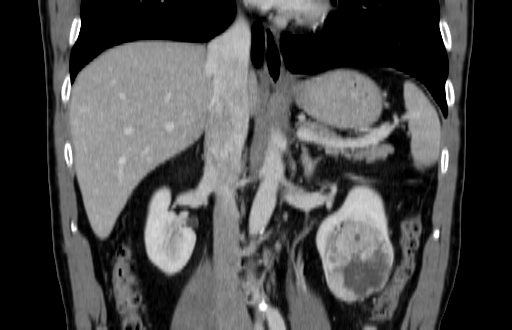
TECHNIQUE: Contrast-enhanced CT, coronal reformat, soft-tissue window.
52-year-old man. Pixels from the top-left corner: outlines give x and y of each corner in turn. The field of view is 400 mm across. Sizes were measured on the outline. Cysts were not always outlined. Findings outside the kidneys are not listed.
FINDINGS:
1. The picture shows the right kidney, 70 × 41 mm; <outline>164 186 171 192 173 210 192 228 196 238 188 261 171 275 165 274 148 258 144 241 150 199</outline>.
2. The picture shows the left kidney, <outline>365 183 382 199 388 235 371 223 349 220 343 225 334 242 321 255 316 245 318 228 327 215 342 205 349 189</outline>.
3. The picture shows a mass in the left kidney, 66 mm in long axis; <outline>350 221 362 221 378 228 389 238 394 250 394 261 384 287 368 297 348 303 334 297 327 287 321 257 326 247 334 242 343 225</outline>.
IMPRESSION: The mass in the left kidney proved to be clear cell RCC.